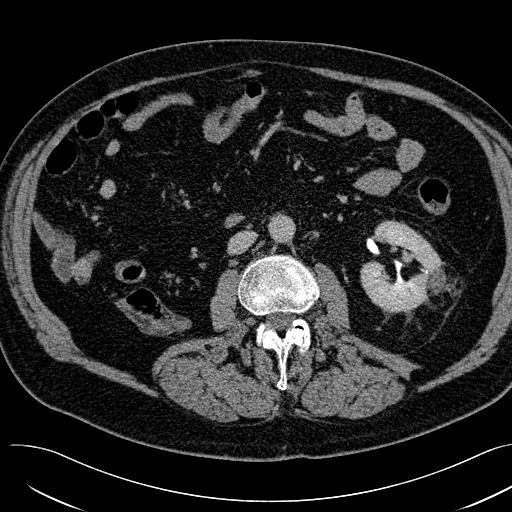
Picture 1: Contrast-enhanced CT (delayed phase), axial slice, soft-tissue window.
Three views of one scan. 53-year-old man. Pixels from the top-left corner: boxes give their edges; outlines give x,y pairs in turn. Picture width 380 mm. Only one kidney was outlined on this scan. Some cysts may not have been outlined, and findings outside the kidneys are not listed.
- Left kidney (part 1 of 2): 9 × 7 mm; box (left=371, top=245, right=380, bottom=256)
- Left kidney (part 2 of 2): outline (384,221,401,222,426,239,442,262,441,267,431,269,427,275,426,301,408,312,383,310,370,300,362,286,360,271,363,264,371,261,384,265,391,280,396,278,392,260,400,258,401,249,398,247,391,252,389,245,376,241,374,235,377,226)
- Mass in the left kidney: 20 × 16 mm; outline (440,268,443,270,446,278,446,287,445,289,436,294,431,293,430,290,426,290,425,286,427,275,431,270)
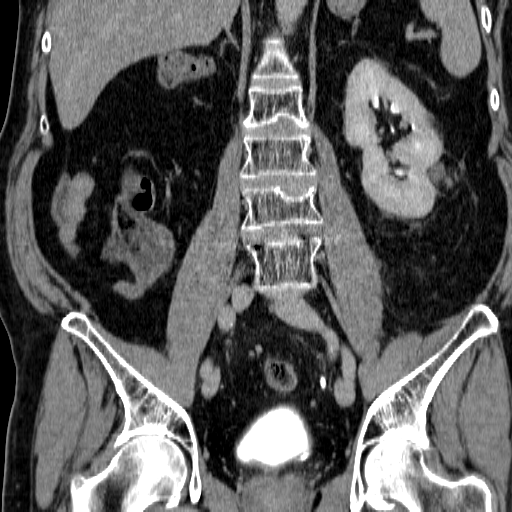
Picture 2: Delayed-phase CT, coronal reformat, soft-tissue window.
- Left kidney (part 1 of 2): 10 × 4 mm; outline (390,121,394,128,394,133,393,134,390,131,389,122)
- Left kidney (part 2 of 2): 127 × 65 mm; outline (365,57,377,59,415,94,432,115,434,125,441,137,443,151,440,158,428,165,424,171,426,177,436,185,438,192,434,206,423,217,386,215,369,198,361,181,362,151,359,148,349,144,344,134,344,103,348,76,355,64)
- Mass in the left kidney: 22 × 18 mm; outline (433,162,442,162,446,174,450,178,451,184,449,185,445,180,440,181,436,185,430,182,425,174,426,167)
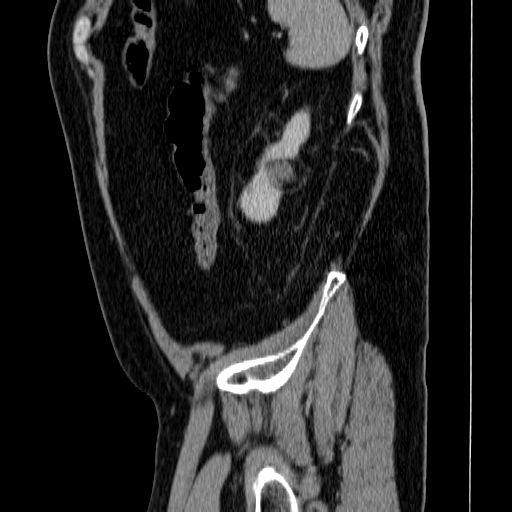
Picture 3: Sagittal reformat of a contrast-enhanced CT (delayed phase), soft-tissue window.
- Left kidney: outline (301,108,308,108,309,134,297,155,285,161,274,162,267,170,269,183,282,192,276,214,266,223,255,223,245,217,237,206,239,194,250,182,256,162,266,146,278,140,293,113)
- Mass in the left kidney: 22 mm in long axis; outline (274,162,289,162,292,167,293,177,288,180,283,181,278,188,272,185,269,182,268,170,271,165)
In three dimensions the mass in the left kidney is 21 × 17 mm across and 20 mm from top to bottom, with a volume near 3.1 mL.